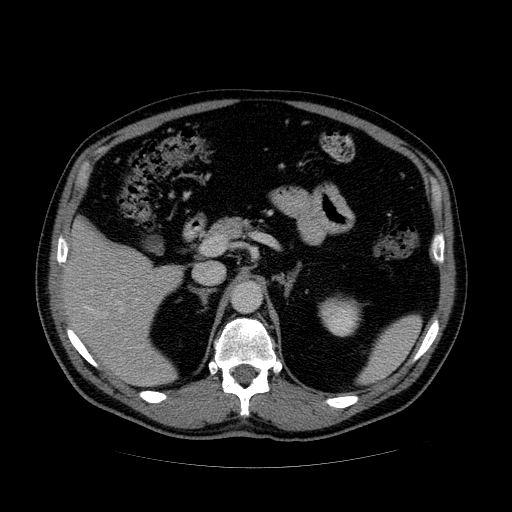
Picture 1: Contrast-enhanced CT (venous phase), axial slice, soft-tissue window.
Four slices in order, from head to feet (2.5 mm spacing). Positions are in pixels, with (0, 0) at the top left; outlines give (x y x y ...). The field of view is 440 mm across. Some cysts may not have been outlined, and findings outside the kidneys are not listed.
- Left kidney: 39 × 35 mm; outline (335 297 353 299 359 305 360 318 358 326 353 333 346 336 340 336 329 332 323 325 319 316 319 304 320 302 328 298)
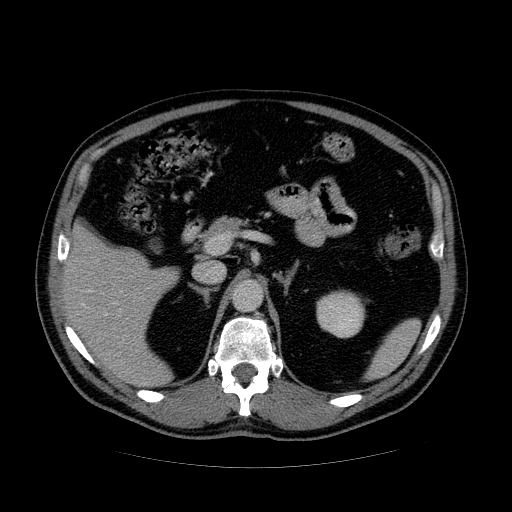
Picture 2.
- Left kidney: 45 × 41 mm; outline (342 290 353 292 359 297 364 305 365 315 359 332 350 337 337 337 321 329 316 316 316 303 320 297 330 292)
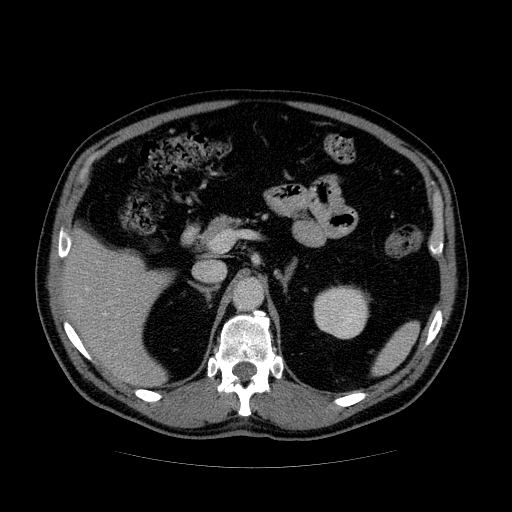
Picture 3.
- Left kidney: 52 × 49 mm; outline (353 285 368 295 366 323 363 330 352 338 340 339 320 330 313 317 315 296 331 286)
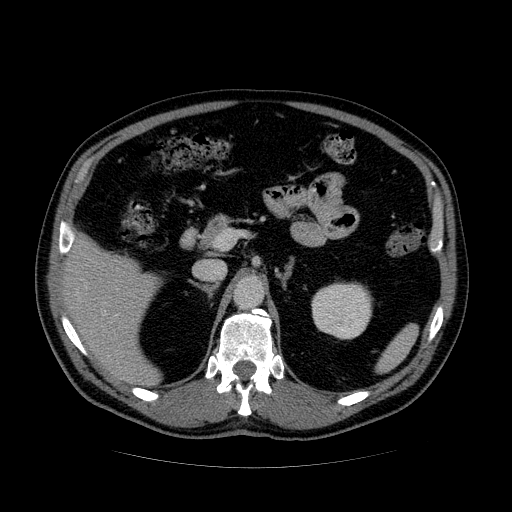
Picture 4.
- Left kidney: 55 mm in long axis; outline (351 282 366 287 372 299 372 313 365 330 351 339 339 339 319 331 312 318 311 303 313 295 320 288 333 283)